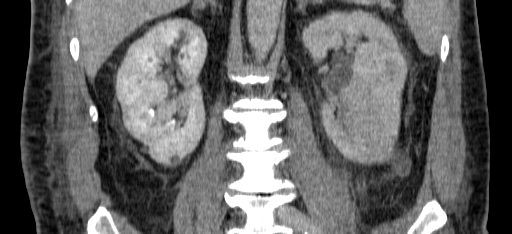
Coronal reformat of a contrast-enhanced CT, soft-tissue window (W 360, L 60).
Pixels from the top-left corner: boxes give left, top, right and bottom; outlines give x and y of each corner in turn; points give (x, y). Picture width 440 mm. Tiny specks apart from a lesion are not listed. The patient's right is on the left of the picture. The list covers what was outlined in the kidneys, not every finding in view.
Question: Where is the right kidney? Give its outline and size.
Answer: <outline>170 17 179 17 200 26 207 42 206 57 198 78 202 88 205 124 195 149 182 159 177 155 171 155 168 158 171 166 167 167 151 158 147 147 132 137 123 126 114 85 120 61 129 44 150 26</outline>, 130 × 76 mm.
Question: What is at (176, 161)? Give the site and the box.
Answer: Right renal cyst, 11 × 10 mm; <box>169 155 181 165</box>.
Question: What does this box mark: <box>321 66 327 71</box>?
Answer: Left kidney (part 1 of 3), 6 × 5 mm.
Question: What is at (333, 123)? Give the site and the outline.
Answer: Left kidney (part 2 of 3), 52 × 16 mm; <outline>329 96 336 98 344 144 342 154 327 135 321 119 321 103</outline>.
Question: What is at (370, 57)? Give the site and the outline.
Answer: Left kidney (part 3 of 3); <outline>332 10 346 12 364 10 379 17 393 31 407 63 408 71 401 91 401 105 386 82 372 78 354 81 354 72 348 65 333 65 333 51 328 51 320 65 313 62 301 39 303 28 313 19</outline>.
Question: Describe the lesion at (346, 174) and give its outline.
Answer: Left renal cyst (part 1 of 3), 16 × 7 mm; <outline>345 168 351 173 350 184 348 184 339 169</outline>.
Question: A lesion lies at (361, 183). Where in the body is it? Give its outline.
Answer: Left renal cyst (part 2 of 3), 15 mm in long axis; <outline>363 176 365 178 366 187 364 193 362 193 356 189 355 182</outline>.
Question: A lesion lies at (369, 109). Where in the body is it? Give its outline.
Answer: Left renal cyst or adjoining cysts (part 3 of 3), 114 mm in long axis; <outline>347 65 353 72 354 82 372 79 386 82 397 96 401 113 396 142 398 147 407 152 410 159 408 175 402 177 397 175 389 163 362 165 344 156 339 103 322 85 333 66</outline>.